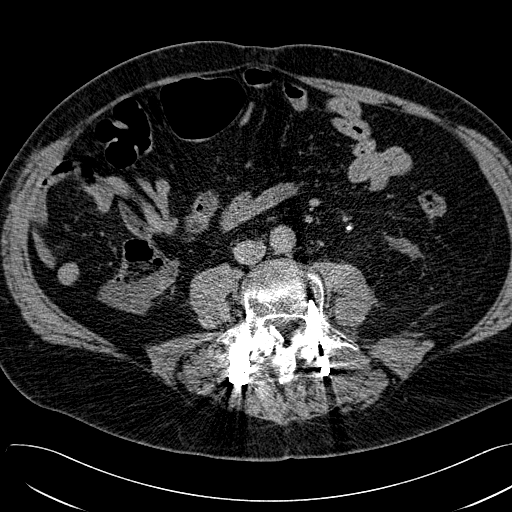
TECHNIQUE: Contrast-enhanced CT (delayed phase), axial slice, soft-tissue window (W 350, L 50).
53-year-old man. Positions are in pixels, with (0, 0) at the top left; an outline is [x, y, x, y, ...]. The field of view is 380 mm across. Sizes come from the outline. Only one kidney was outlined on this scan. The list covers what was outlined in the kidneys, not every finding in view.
FINDINGS: The picture shows the left kidney, outline [400, 239, 405, 239, 411, 245, 415, 246, 418, 252, 418, 256, 412, 257, 406, 253, 401, 252, 399, 248, 401, 245].